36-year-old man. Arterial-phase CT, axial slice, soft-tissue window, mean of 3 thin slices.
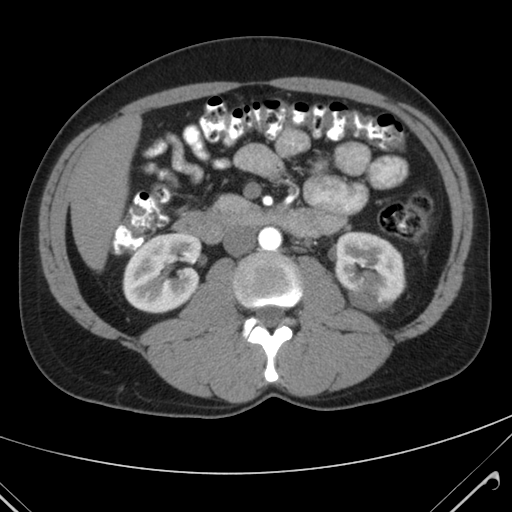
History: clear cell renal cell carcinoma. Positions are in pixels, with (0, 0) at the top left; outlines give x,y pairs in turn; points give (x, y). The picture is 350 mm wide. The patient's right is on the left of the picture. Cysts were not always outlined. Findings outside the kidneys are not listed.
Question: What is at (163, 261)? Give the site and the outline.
Answer: Right kidney, 65 mm in long axis; outline (174,233,191,235,199,239,201,246,200,255,191,266,198,273,199,279,188,301,169,311,159,313,143,311,127,302,123,289,125,268,133,254,147,240,158,235).
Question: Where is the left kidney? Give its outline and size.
Answer: Outline (347,233,374,235,387,241,399,252,405,283,403,292,392,302,378,300,374,288,365,283,349,290,342,286,336,273,337,242,342,235), 58 × 44 mm.